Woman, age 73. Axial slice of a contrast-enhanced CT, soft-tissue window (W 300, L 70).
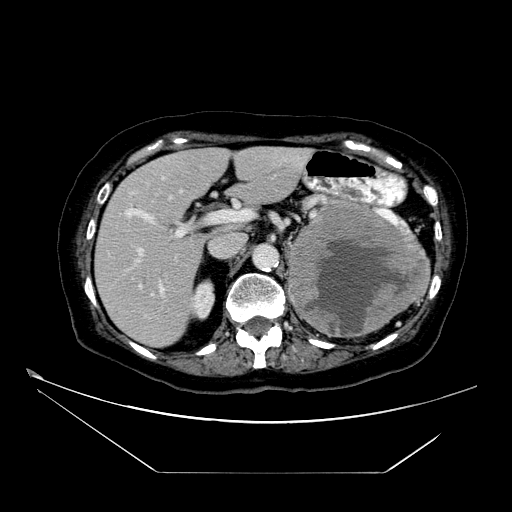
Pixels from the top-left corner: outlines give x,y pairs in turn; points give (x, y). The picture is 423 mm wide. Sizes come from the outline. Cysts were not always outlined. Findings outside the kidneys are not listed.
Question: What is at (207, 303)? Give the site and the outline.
Answer: Right kidney, 3.4 × 1.9 cm; outline (210,280,213,286,214,301,207,318,198,319,192,316,192,296,199,282).
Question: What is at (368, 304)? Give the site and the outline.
Answer: Region outlined for the mass in the left kidney; outline (330,199,361,203,375,212,379,221,380,238,391,263,403,271,419,272,418,276,413,276,416,283,412,289,415,296,408,307,379,329,362,336,329,337,314,329,294,311,288,293,287,258,291,245,316,210).
The mass in the left kidney proved to be clear cell RCC.